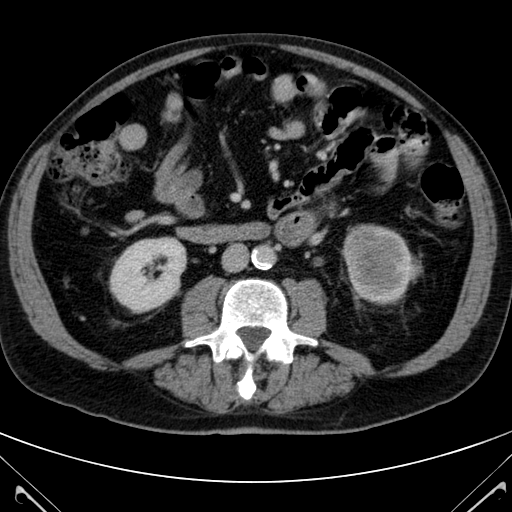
Picture 1: Contrast-enhanced CT (venous phase), axial slice, soft-tissue window (W 350, L 50).
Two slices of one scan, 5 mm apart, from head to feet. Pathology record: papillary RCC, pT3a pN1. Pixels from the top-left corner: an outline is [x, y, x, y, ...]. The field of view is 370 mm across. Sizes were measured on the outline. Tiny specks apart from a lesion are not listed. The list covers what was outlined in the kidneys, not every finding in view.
[{"finding": "right kidney", "details": "6.4 cm in long axis, averaging 110 HU", "outline": "[160, 237, 176, 238, 184, 245, 187, 259, 186, 267, 180, 276, 179, 293, 161, 306, 139, 313, 121, 305, 109, 289, 109, 277, 116, 258, 127, 247, 142, 239]"}, {"finding": "mass in the left kidney", "details": "5.4 × 4.3 cm, averaging 55 HU", "outline": "[373, 224, 385, 227, 401, 245, 404, 255, 401, 278, 393, 289, 383, 294, 369, 293, 349, 276, 342, 250, 349, 230, 356, 225]"}, {"finding": "left kidney", "details": "averaging 95 HU", "outline": "[388, 228, 403, 237, 418, 273, 409, 283, 400, 300, 390, 304, 377, 304, 359, 298, 353, 290, 349, 277, 362, 289, 375, 296, 393, 289, 399, 283, 405, 254, 400, 242]"}]
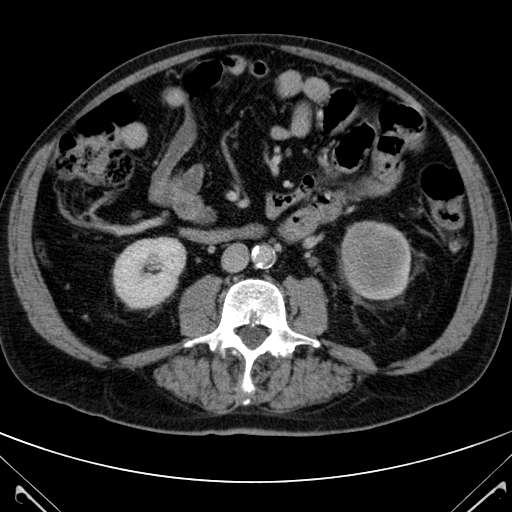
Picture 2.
[{"finding": "right kidney", "details": "6.1 × 4.8 cm, about 115 HU", "outline": "[168, 237, 180, 241, 186, 252, 185, 266, 177, 278, 175, 290, 165, 301, 153, 307, 134, 309, 116, 296, 112, 282, 112, 269, 116, 256, 126, 246, 146, 238]"}, {"finding": "mass in the left kidney", "details": "5.8 cm in long axis, about 60 HU", "outline": "[374, 221, 389, 224, 403, 232, 407, 242, 408, 260, 403, 280, 388, 295, 372, 296, 353, 291, 339, 271, 341, 243, 348, 227, 356, 222]"}, {"finding": "left kidney", "details": "averaging 100 HU", "outline": "[408, 243, 410, 269, 408, 282, 402, 294, 385, 300, 375, 300, 356, 294, 383, 297, 394, 291, 405, 277, 409, 260]"}]